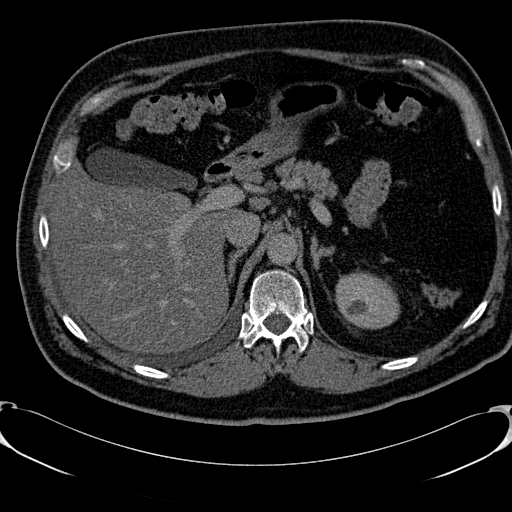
Picture 1: Axial slice of a venous-phase CT, soft-tissue window.
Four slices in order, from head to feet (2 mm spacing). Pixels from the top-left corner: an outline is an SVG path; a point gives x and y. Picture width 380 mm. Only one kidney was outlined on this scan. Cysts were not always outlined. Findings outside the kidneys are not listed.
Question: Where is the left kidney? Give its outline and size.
Answer: Outline M363 272L387 280L396 294L400 311L397 317L389 324L377 328L361 327L347 321L335 302V288L340 277Z, 52 mm in long axis.
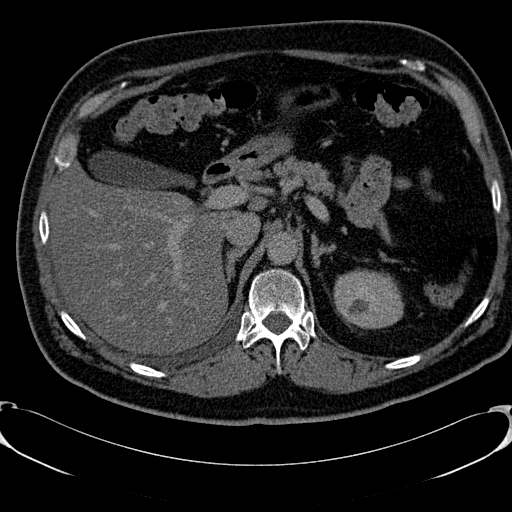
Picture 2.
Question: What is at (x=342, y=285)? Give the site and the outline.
Answer: Left kidney, 57 × 45 mm; outline M358 269L387 273L393 277L404 305L402 316L392 324L378 328H365L347 321L336 310L333 302L335 280L340 275Z.
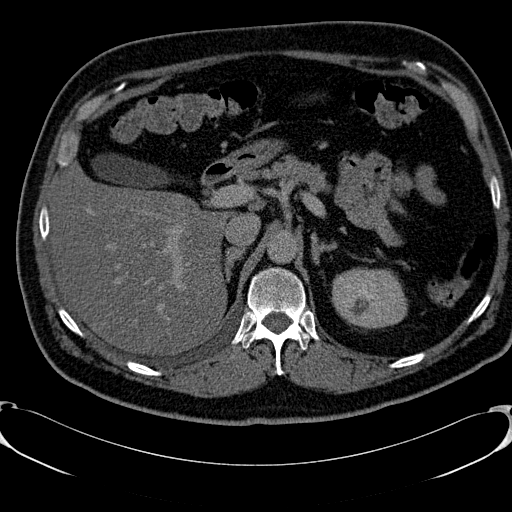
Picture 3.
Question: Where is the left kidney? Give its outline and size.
Answer: Outline M354 268L390 269L402 285L407 299V313L400 321L378 328L352 324L336 311L331 301L332 279L336 275Z, 61 mm in long axis.
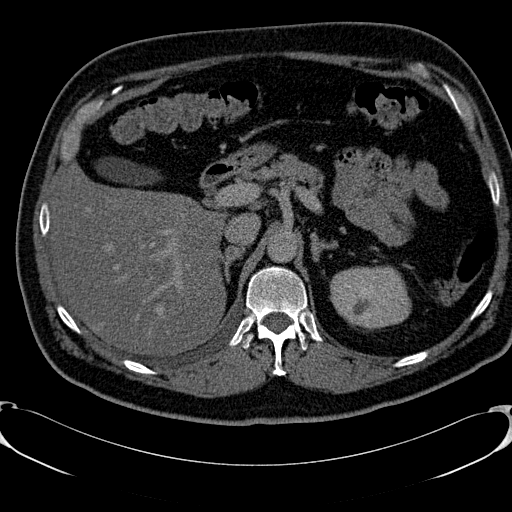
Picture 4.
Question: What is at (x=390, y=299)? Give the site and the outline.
Answer: Left kidney, 64 × 50 mm; outline M389 266L396 269L405 284L411 305L409 313L403 320L380 328L369 329L350 323L336 311L330 300L329 286L335 273L355 267Z.